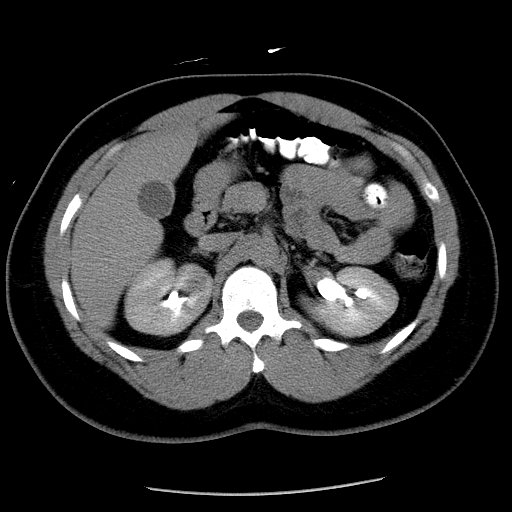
Picture 1: Delayed-phase CT, axial slice, soft-tissue window (W 300, L 70).
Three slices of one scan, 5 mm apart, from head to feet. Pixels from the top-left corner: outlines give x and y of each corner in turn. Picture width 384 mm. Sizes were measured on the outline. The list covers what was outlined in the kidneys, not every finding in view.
- Right kidney: 72 × 57 mm; <outline>161 257 172 258 177 266 186 262 197 264 212 279 210 298 201 315 182 331 168 336 140 332 130 326 124 315 126 288 140 269</outline>
- Outer part of the tumor in the upper pole of the right kidney: 12 mm in long axis; <outline>193 278 198 280 200 283 200 290 188 292 185 287 186 280</outline>
- Left kidney: 75 × 54 mm; <outline>358 266 372 270 392 284 397 292 398 302 394 313 373 332 362 336 345 337 312 320 299 302 300 295 311 298 318 295 315 287 311 289 312 284 342 268</outline>
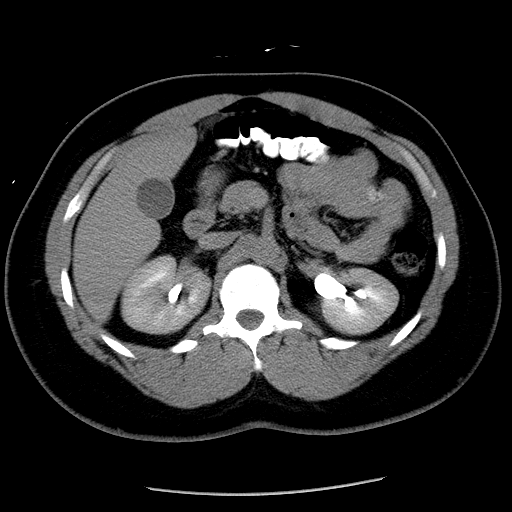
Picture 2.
- Right kidney: 73 × 58 mm; <outline>168 254 178 263 187 262 200 268 211 280 209 296 201 313 180 330 169 334 150 334 134 329 123 321 120 308 122 290 133 272 145 261</outline>
- Left kidney: 66 × 53 mm; <outline>363 267 388 279 398 292 398 302 394 312 375 330 359 335 346 335 332 329 321 317 314 287 316 276 342 268</outline>
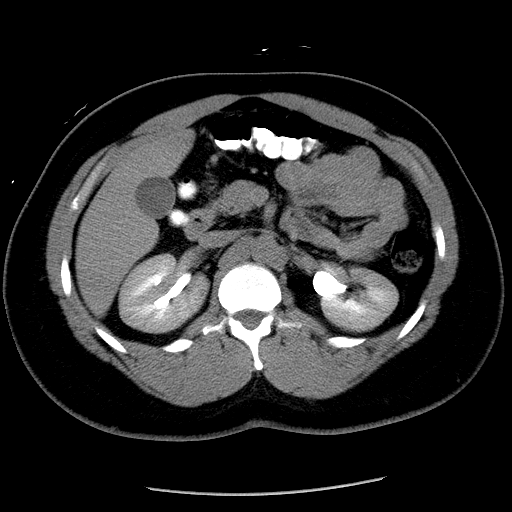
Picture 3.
- Right kidney: 73 × 57 mm; <outline>168 252 183 259 192 273 198 272 205 274 209 282 205 300 199 311 178 328 163 333 148 333 127 325 121 319 118 308 120 287 130 270 143 260</outline>
- Left kidney: 66 × 50 mm; <outline>337 266 365 267 384 276 395 285 398 292 397 304 381 324 370 330 362 332 343 330 333 325 324 316 312 283 315 273 320 276 322 272</outline>